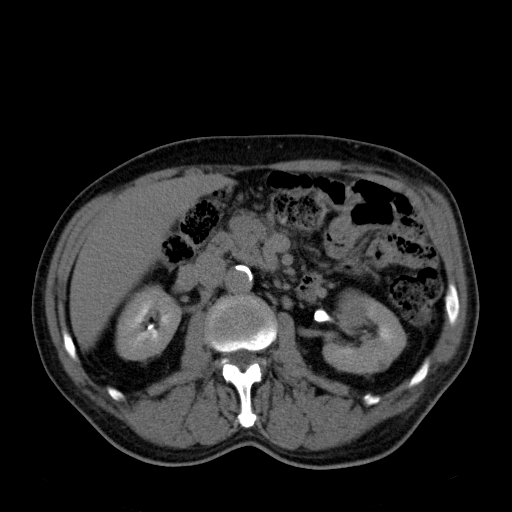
Delayed-phase CT, axial slice, soft-tissue window (W 400, L 90).
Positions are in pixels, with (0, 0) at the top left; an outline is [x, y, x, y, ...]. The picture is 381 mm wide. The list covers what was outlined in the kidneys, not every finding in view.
The right kidney is seen (62 mm in long axis, about 90 HU); outline [147, 284, 159, 284, 181, 307, 177, 328, 160, 355, 145, 361, 124, 359, 117, 353, 115, 346, 118, 316, 134, 291]. The outer part of the left renal mass is seen (34 mm in long axis); outline [347, 288, 357, 289, 367, 297, 366, 322, 354, 332, 341, 330, 335, 315, 338, 296]. Left kidney: mean 75 HU; outline [368, 295, 386, 306, 397, 317, 406, 335, 406, 344, 399, 356, 381, 371, 364, 375, 337, 370, 324, 358, 322, 352, 324, 340, 320, 333, 331, 330, 337, 331, 342, 338, 353, 342, 355, 339, 353, 337, 338, 330, 336, 325, 331, 323, 334, 315, 341, 330, 346, 333, 354, 333, 364, 326, 368, 317].